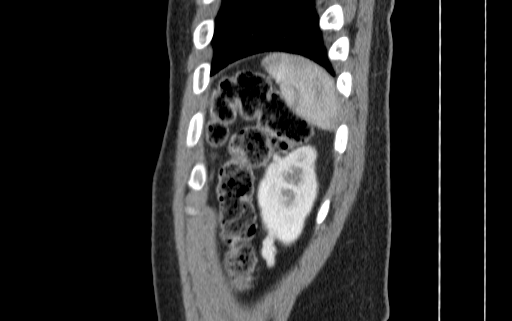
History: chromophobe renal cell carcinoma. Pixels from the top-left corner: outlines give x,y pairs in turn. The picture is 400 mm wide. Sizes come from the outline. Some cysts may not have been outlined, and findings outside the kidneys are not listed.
- Left kidney: 82 mm in long axis; outline (299,146,313,146,317,153,317,196,299,238,285,246,263,228,256,199,257,185,266,165,274,157,283,155)
Arterial-phase CT, sagittal reformat, soft-tissue window (W 400, L 40).